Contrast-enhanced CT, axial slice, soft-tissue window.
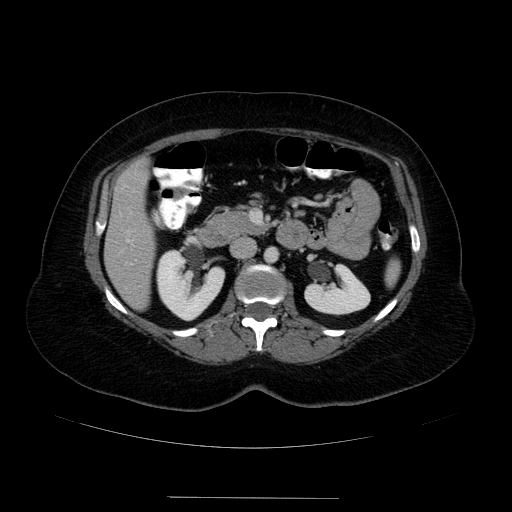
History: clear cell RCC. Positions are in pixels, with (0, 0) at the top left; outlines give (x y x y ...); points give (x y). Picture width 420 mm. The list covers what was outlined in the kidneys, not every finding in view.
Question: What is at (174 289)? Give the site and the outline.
Answer: Right kidney, 61 mm in long axis; outline (166 251 180 251 186 259 186 269 192 270 200 282 208 268 213 266 222 268 225 273 217 295 192 320 184 320 171 313 157 291 157 264).
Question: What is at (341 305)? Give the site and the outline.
Answer: Left kidney, 55 mm in long axis; outline (337 264 343 264 367 288 370 299 365 308 357 311 327 314 315 310 306 303 305 287 318 274 327 272 330 277 326 283 337 283 334 268).